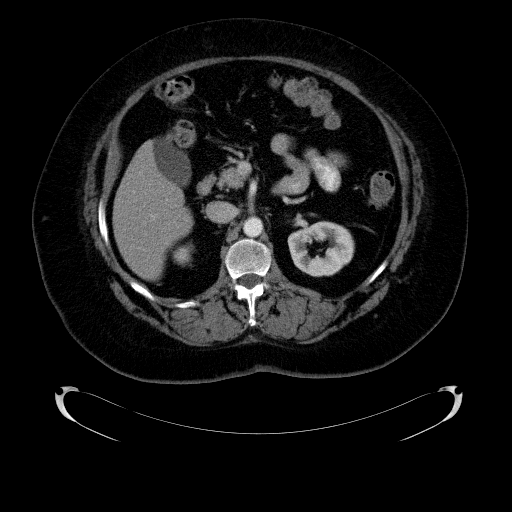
Axial slice of a contrast-enhanced CT, soft-tissue window (W 400, L 90).
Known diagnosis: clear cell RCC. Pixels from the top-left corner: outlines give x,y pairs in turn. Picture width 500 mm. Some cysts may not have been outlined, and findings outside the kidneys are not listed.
- Right kidney: 25 × 19 mm; outline (189,243,192,244,193,249,190,254,190,262,183,265,175,263,172,256,173,250,181,245)
- Left kidney: 67 mm in long axis; outline (320,221,339,224,349,231,354,243,349,263,335,273,312,276,293,264,287,242,290,234)